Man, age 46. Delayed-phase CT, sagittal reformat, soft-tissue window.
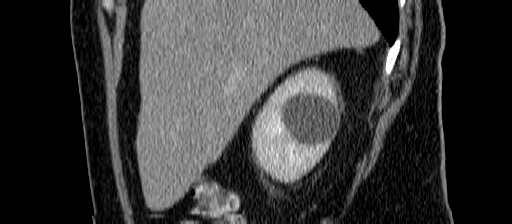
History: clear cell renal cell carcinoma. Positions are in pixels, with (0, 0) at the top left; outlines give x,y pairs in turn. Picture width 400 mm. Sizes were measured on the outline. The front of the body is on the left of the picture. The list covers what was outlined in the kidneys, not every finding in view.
The picture shows the right kidney, outline (304,67,315,67,333,77,337,86,338,107,318,92,297,92,281,105,279,119,284,130,298,143,313,147,328,141,330,143,321,158,296,181,279,181,255,162,251,145,252,125,257,113,276,86,290,74). The picture shows a cyst in the middle part of the right kidney, 4.9 cm in long axis; outline (296,93,318,93,334,103,339,110,338,130,332,139,324,143,307,146,298,143,284,130,280,120,283,102).